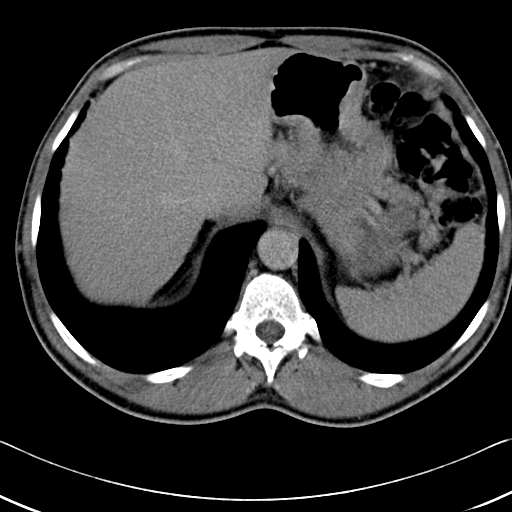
Picture 1: Delayed-phase CT, axial slice, soft-tissue window (W 300, L 70).
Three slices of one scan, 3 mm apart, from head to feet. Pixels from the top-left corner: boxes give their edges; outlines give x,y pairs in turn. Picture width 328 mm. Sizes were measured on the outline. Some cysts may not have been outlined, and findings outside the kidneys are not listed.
The picture shows the edge of the left renal mass, 56 × 33 mm; outline (399,207,409,212,412,219,409,230,403,236,409,248,401,255,400,260,375,275,363,275,361,279,352,278,339,255,339,242,360,228,369,230,370,225,382,220,390,209).
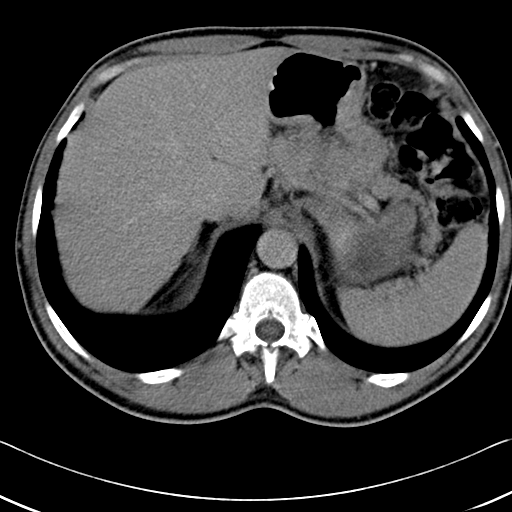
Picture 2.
The picture shows the right kidney (part 1 of 2), 5 × 3 mm; box (left=187, top=291, right=192, bottom=297). Right kidney (part 2 of 2): box (left=194, top=276, right=198, bottom=282). Edge of the left renal mass: 68 × 42 mm; outline (402,202,415,209,416,225,412,233,412,246,416,253,411,263,372,281,341,286,331,245,336,235,364,219,378,218,391,204).
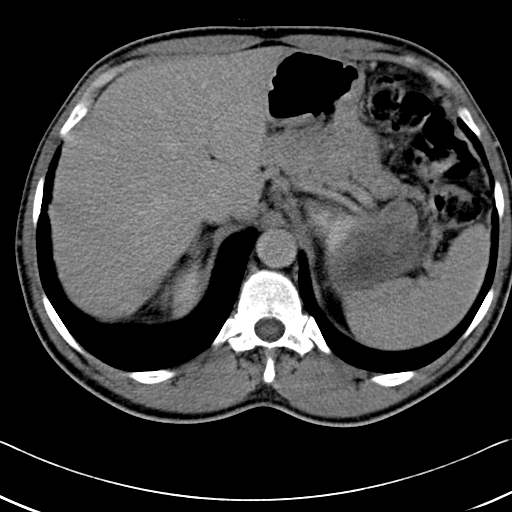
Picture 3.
Right kidney: outline (192,263,197,263,200,268,207,270,204,287,190,310,182,315,172,316,170,304,161,302,160,297,180,272). The left kidney is seen (15 × 8 mm); outline (311,214,324,215,327,221,326,232,321,231,312,221). The picture shows the outer part of the left renal mass, 74 × 54 mm; outline (394,200,409,202,416,207,418,228,423,238,423,251,417,267,372,287,337,293,330,282,325,234,330,225,345,215,375,213).